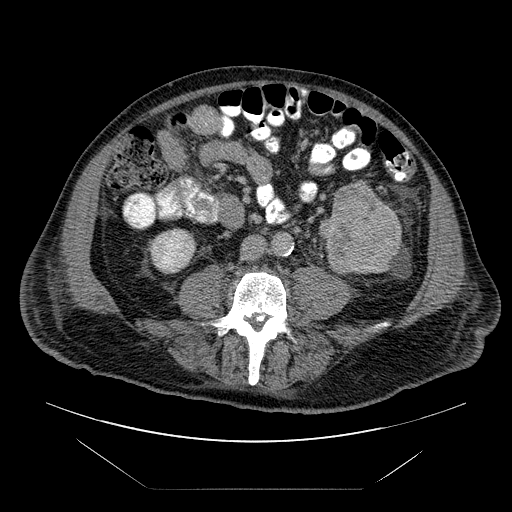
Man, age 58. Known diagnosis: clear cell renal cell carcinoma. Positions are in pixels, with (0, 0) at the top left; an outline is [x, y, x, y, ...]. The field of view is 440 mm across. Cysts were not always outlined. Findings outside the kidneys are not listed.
The right kidney is seen (4.3 × 3.8 cm); outline [179, 228, 187, 230, 192, 233, 195, 241, 195, 252, 188, 265, 181, 270, 171, 273, 163, 273, 158, 270, 151, 262, 148, 248, 149, 243, 155, 235, 165, 230]. Left renal cyst: 9.7 × 7.2 cm; outline [363, 180, 394, 210, 401, 224, 402, 242, 410, 252, 411, 272, 408, 278, 395, 278, 385, 271, 343, 275, 332, 270, 327, 258, 326, 241, 319, 235, 319, 227, 321, 220, 332, 214, 334, 194, 342, 186].
Contrast-enhanced CT, axial slice, soft-tissue window.